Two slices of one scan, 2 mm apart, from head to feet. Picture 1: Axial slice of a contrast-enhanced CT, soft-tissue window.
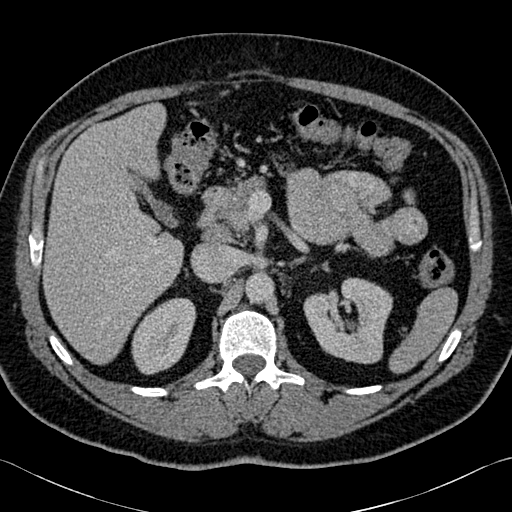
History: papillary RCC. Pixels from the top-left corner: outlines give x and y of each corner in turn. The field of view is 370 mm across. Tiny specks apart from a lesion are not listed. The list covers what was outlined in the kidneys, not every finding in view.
FINDINGS:
1. The right kidney is seen (64 × 38 mm); <outline>171 299 190 300 195 308 195 318 181 357 156 373 142 373 132 352 133 337 147 313</outline>.
2. Left kidney: 69 × 61 mm; <outline>349 278 357 278 380 286 392 300 382 334 381 357 371 363 362 363 326 352 315 337 305 316 303 306 307 297 314 294 334 294 337 298 336 311 339 324 346 332 350 333 354 330 358 314 354 304 341 302 342 283</outline>.
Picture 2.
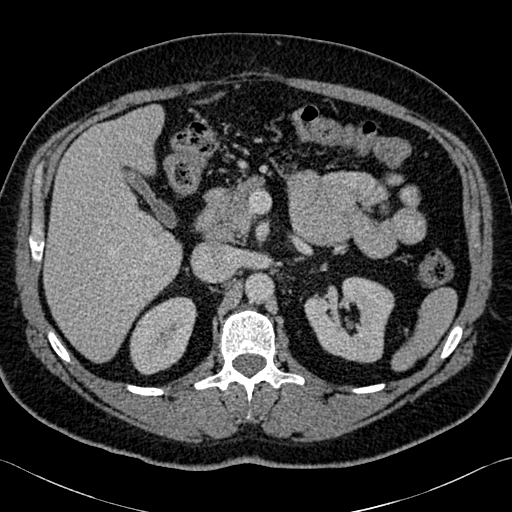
FINDINGS:
1. The right kidney is seen (65 mm in long axis); <outline>183 297 190 299 195 306 196 316 182 356 170 366 152 374 143 374 138 371 131 358 130 345 139 320 149 309 171 298</outline>.
2. Left kidney: 68 × 62 mm; <outline>351 277 360 277 387 287 393 296 393 305 384 327 381 357 374 361 362 362 323 349 306 316 304 306 307 299 317 295 335 294 340 325 352 334 356 332 355 324 358 321 360 311 356 305 342 301 344 281</outline>.